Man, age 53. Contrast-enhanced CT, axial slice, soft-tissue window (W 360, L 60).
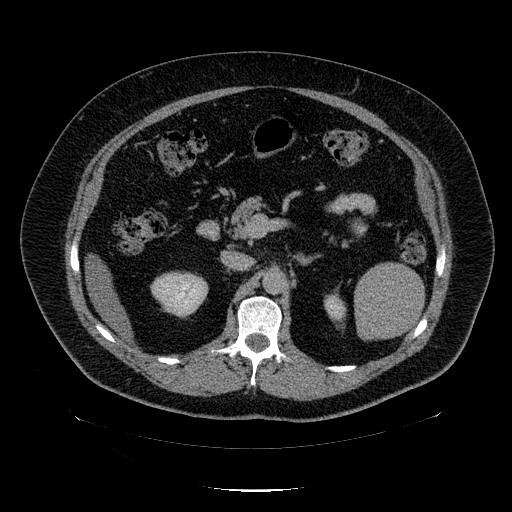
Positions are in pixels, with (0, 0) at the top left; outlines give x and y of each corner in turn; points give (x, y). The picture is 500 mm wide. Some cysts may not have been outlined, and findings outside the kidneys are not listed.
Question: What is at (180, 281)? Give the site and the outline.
Answer: Right kidney, 57 × 46 mm; <outline>171 271 196 274 206 281 208 288 206 298 195 312 185 317 165 312 151 293 150 286 156 277</outline>.
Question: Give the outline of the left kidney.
Answer: <outline>334 292 337 292 340 298 345 303 346 310 345 319 343 321 344 326 342 327 337 325 336 323 332 322 324 308 323 301 324 296 327 294</outline>, 36 mm in long axis.